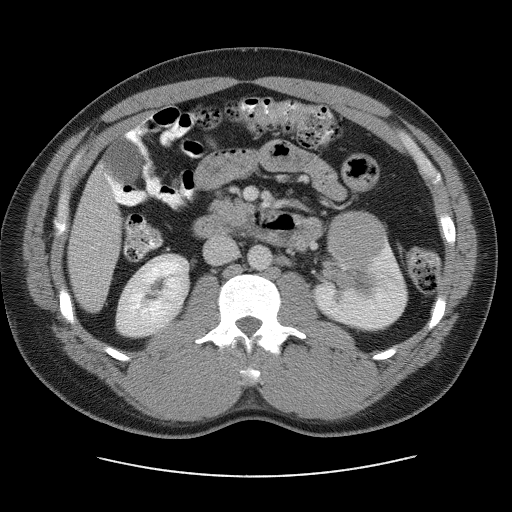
Picture 1: Axial slice of a contrast-enhanced CT, soft-tissue window (W 400, L 40).
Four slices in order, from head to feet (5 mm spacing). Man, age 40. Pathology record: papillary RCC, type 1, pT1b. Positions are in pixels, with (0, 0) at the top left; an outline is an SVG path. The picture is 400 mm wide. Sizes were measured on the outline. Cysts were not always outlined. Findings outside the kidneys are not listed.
[{"finding": "right kidney", "details": "7.8 × 4.8 cm, mean 145 HU", "outline": "M172 252L180 254L187 262L189 282L180 313L155 332L139 336L121 334L115 326V313L127 280L138 268L158 254Z"}, {"finding": "left renal mass", "details": "5.0 cm in long axis, about 70 HU", "outline": "M368 211L377 217L385 230V246L367 270L351 268L348 263L336 259L328 250L329 224L341 212Z"}, {"finding": "left kidney", "details": "7.8 cm in long axis", "outline": "M388 241L408 291L404 309L397 320L383 328L366 330L325 316L318 308L312 290L316 282L315 273L322 269L327 248L335 259L347 263L351 268L366 271Z"}]
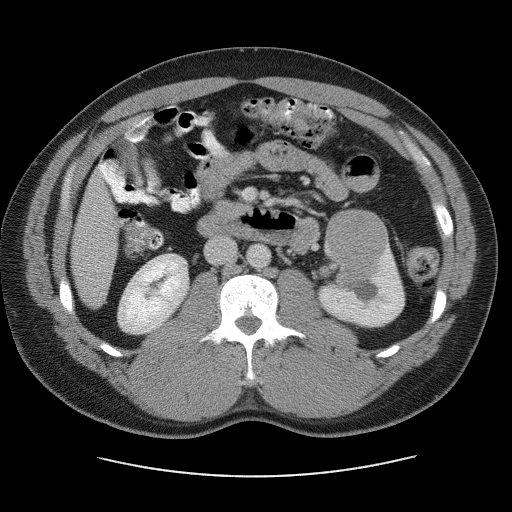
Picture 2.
[{"finding": "right kidney", "details": "7.5 × 4.4 cm, averaging 155 HU", "outline": "M173 252L181 254L188 265L189 283L177 310L163 323L149 331L133 334L122 331L116 318L117 307L121 294L133 274L148 260L160 253Z"}, {"finding": "left renal mass", "details": "6.0 × 5.2 cm, mean 70 HU", "outline": "M343 209L370 210L381 218L386 228L388 251L372 275L343 281L338 277V266L325 252L327 223L332 214Z"}, {"finding": "left kidney", "details": "7.6 × 7.1 cm", "outline": "M390 246L405 293L404 306L396 319L382 326L365 327L342 321L326 313L317 296V289L324 281L318 278V272L327 261L325 253L338 266V277L344 282L372 275Z"}]
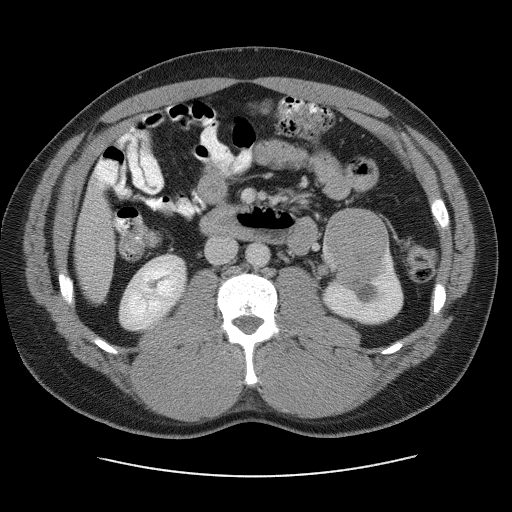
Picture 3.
[{"finding": "right kidney", "details": "7.2 × 4.0 cm, averaging 155 HU", "outline": "M173 253L180 256L186 266V283L180 298L170 312L146 328L131 330L121 326L118 318L119 303L136 270L159 254Z"}, {"finding": "left renal mass", "details": "6.3 cm in long axis, about 70 HU", "outline": "M360 207L370 209L381 215L387 230L388 258L376 275L357 283L341 284L336 278L332 263L325 258V226L329 217L341 209Z"}, {"finding": "left kidney", "outline": "M323 248L324 258L332 263L335 278L342 285L365 282L376 275L387 261L390 251L403 293L401 308L396 316L383 323H360L335 314L327 308L321 295L322 287L330 277H321L319 270L323 262Z"}]
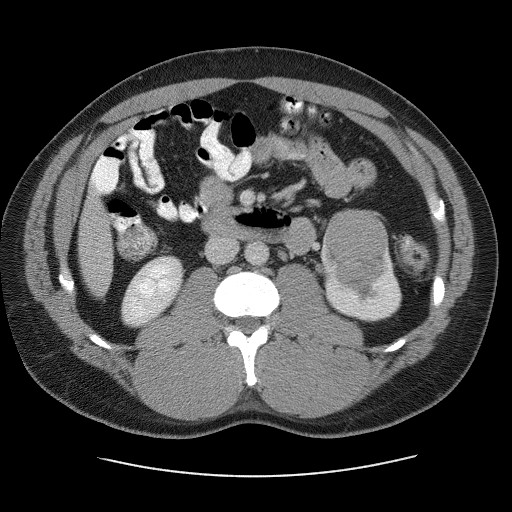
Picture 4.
[{"finding": "right kidney", "details": "6.7 cm in long axis, about 155 HU", "outline": "M160 255H173L180 258L183 269L180 289L170 305L146 323L131 325L124 323L121 316V304L126 288L136 271L145 263Z"}, {"finding": "left renal mass", "details": "6.3 cm in long axis, averaging 65 HU", "outline": "M345 208L377 211L387 234V265L379 275L365 282L340 283L323 252L325 229L333 213Z"}, {"finding": "left kidney", "details": "about 125 HU", "outline": "M322 249L325 259L331 263L333 274L342 284H360L377 277L388 265L389 252L401 292L396 312L379 320L366 321L331 307L325 299L324 278L320 269Z"}]